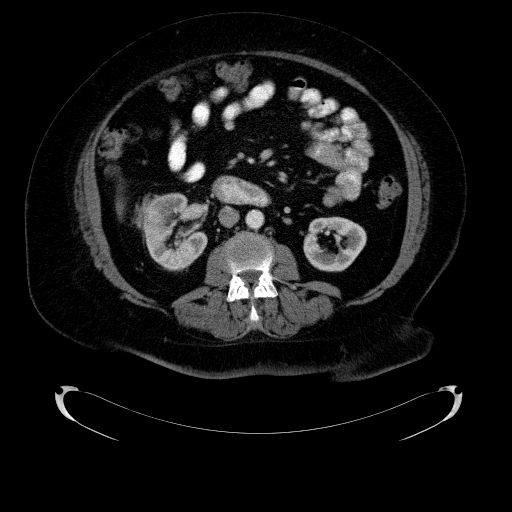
Picture 1: Contrast-enhanced CT, axial slice, soft-tissue window (W 400, L 90).
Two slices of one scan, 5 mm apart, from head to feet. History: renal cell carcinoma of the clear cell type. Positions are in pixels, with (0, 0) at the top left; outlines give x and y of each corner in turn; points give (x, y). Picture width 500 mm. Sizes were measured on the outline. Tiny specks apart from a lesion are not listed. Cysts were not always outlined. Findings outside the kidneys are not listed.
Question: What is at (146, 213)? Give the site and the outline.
Answer: Outer part of the region outlined for the mass in the middle part of the right kidney; <outline>144 199 146 199 151 200 153 203 154 206 157 209 158 211 158 218 156 222 154 223 144 224 143 226 139 227 137 226 136 224 133 222 133 219 135 216 135 211 136 207 140 206</outline>.
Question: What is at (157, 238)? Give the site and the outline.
Answer: Right kidney, 77 mm in long axis; <outline>183 194 196 215 199 226 197 230 206 235 206 245 202 253 183 269 164 269 151 257 141 228 144 225 156 223 158 219 159 211 151 200 158 195</outline>.
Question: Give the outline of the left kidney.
Answer: <outline>320 217 342 217 359 224 365 230 365 244 345 269 338 271 318 269 307 259 303 251 303 242 314 219</outline>, 64 × 56 mm.
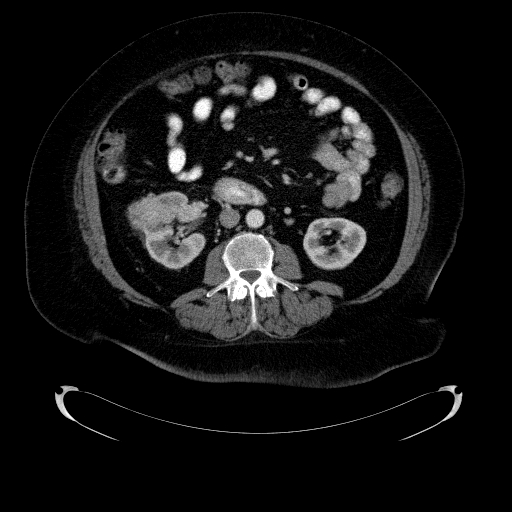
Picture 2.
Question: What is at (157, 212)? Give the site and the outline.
Answer: Region outlined for the mass in the middle part of the right kidney; <outline>143 197 156 197 167 207 167 220 158 224 153 230 135 230 131 226 126 212 129 204</outline>.
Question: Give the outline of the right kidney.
Answer: <outline>170 191 178 191 187 196 197 215 198 224 192 231 203 234 205 240 200 253 190 263 176 269 168 268 150 257 141 232 153 231 158 224 167 220 167 207 154 196</outline>.
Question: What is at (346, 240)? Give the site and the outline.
Answer: Left kidney, 63 mm in long axis; <outline>330 217 341 217 352 221 365 231 364 246 352 262 341 268 326 269 317 266 303 246 303 238 313 221</outline>.